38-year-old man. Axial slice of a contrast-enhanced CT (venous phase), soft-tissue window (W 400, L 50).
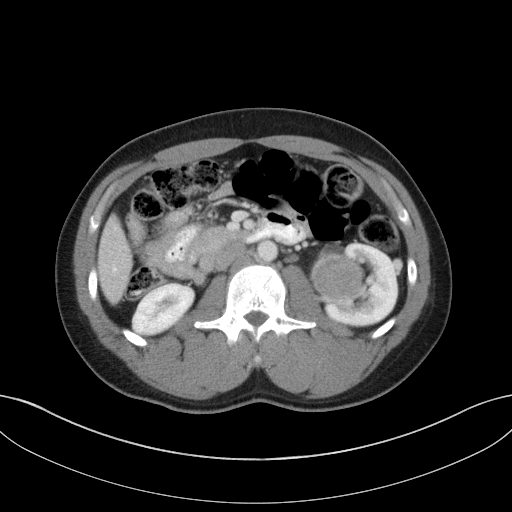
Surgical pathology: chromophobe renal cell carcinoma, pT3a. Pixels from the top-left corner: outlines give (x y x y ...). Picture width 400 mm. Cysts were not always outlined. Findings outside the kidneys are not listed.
Right kidney: 57 × 33 mm, about 185 HU; outline (170 282 192 288 194 292 192 304 169 329 153 335 143 335 133 329 133 313 146 293). The picture shows a mass in the left kidney, 48 × 40 mm, about 80 HU; outline (326 246 339 249 363 272 360 294 348 303 321 300 309 277 314 261). The left kidney is seen; outline (353 242 385 252 392 258 396 270 398 291 394 308 381 322 366 326 337 322 326 316 323 301 345 304 359 296 362 290 364 273 361 267 340 251).